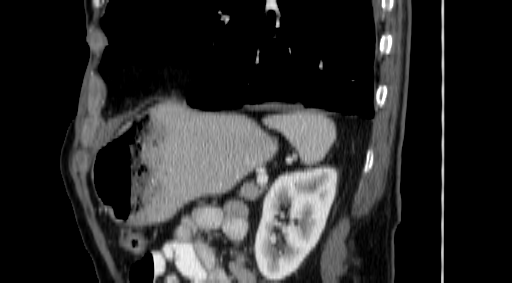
Sagittal reformat of a contrast-enhanced CT, soft-tissue window.
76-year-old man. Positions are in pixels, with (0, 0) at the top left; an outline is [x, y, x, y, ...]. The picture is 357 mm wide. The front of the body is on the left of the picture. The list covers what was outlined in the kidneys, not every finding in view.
Left kidney: 90 × 48 mm; outline [319, 165, 329, 165, 336, 169, 336, 192, 315, 246, 290, 274, 281, 277, 263, 274, 255, 257, 255, 241, 262, 204, 274, 179, 284, 172, 298, 172].